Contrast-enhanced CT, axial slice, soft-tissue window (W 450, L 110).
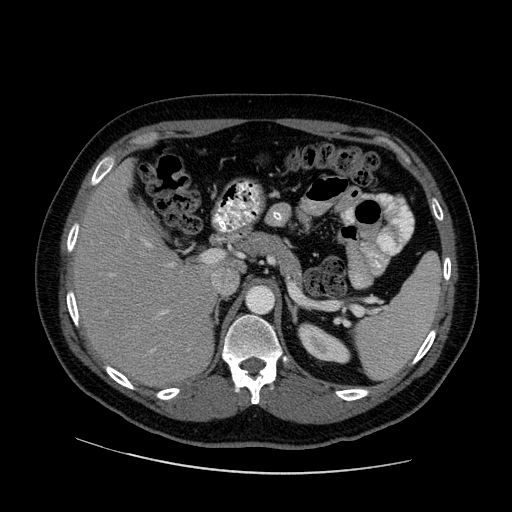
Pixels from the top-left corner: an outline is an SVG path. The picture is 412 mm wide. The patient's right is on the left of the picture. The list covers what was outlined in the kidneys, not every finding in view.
[{"finding": "left kidney", "details": "5.0 × 2.3 cm, mean 170 HU", "outline": "M310 323L335 336L349 350V361L338 363L321 360L313 356L303 347L297 334L299 325Z"}]